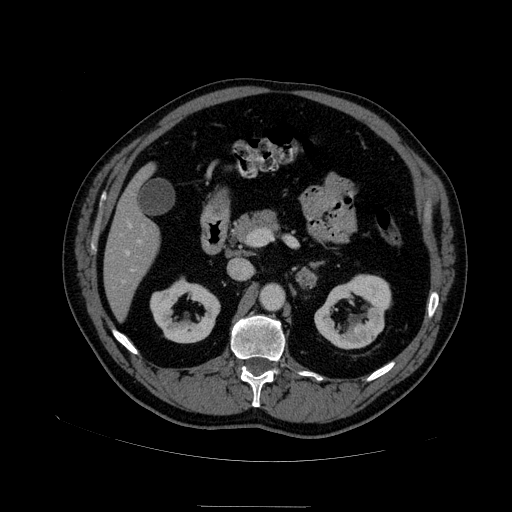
Picture 1: Axial slice of a contrast-enhanced CT, soft-tissue window.
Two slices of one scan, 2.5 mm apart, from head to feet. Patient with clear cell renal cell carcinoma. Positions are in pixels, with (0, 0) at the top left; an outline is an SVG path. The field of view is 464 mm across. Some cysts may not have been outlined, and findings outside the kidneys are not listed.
| Finding | Details | Position |
|---|---|---|
| Right kidney | – | outline M182 276L190 283L204 286L217 298L220 305L211 332L206 338L192 343H177L165 338L150 308L152 293L164 290Z |
| Left kidney | – | outline M358 274L380 276L389 284L391 303L384 313V327L376 338L371 329L358 322L348 325L345 335L352 344L363 345L372 341L364 347L346 349L335 346L324 338L315 326L314 316L329 291Z |
| Outer part of the tumor in the upper pole of the left kidney | 2.8 × 1.9 cm | outline M360 323L371 329L375 338L363 344L352 343L348 340L346 331L349 324Z |
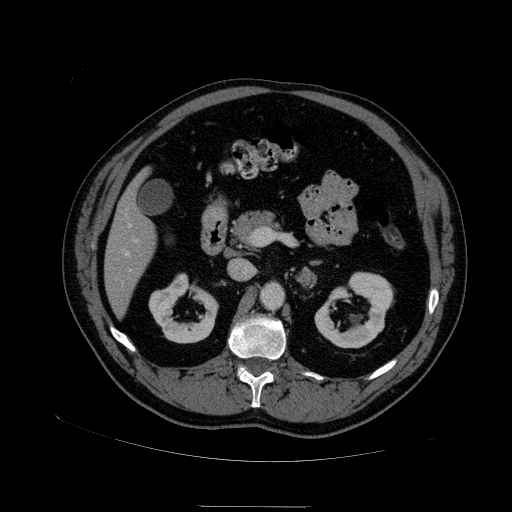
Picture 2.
| Finding | Details | Position |
|---|---|---|
| Right kidney | – | outline M180 273L187 275L190 283L194 282L207 291L218 304L210 333L194 343H177L165 338L148 304L152 291L169 285Z |
| Left kidney | – | outline M354 272H370L385 277L391 284L393 300L386 310L384 327L376 338L362 347H340L319 333L315 325V312L334 287L346 284Z |
| Outer part of the tumor in the upper pole of the left kidney | 1.8 × 1.5 cm | outline M357 325H361L367 329L368 336L363 340H355L350 337V330Z |